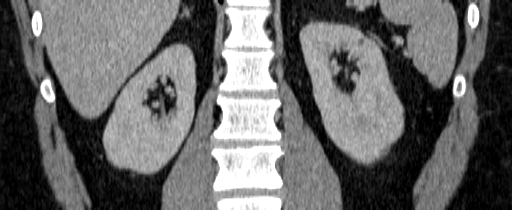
TECHNIQUE: Coronal reformat of a contrast-enhanced CT, soft-tissue window (W 350, L 50).
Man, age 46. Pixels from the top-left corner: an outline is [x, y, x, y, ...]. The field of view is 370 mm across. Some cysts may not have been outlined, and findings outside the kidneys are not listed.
FINDINGS:
1. Right kidney: 103 mm in long axis; outline [170, 44, 186, 44, 194, 58, 196, 84, 193, 118, 179, 149, 155, 173, 138, 173, 130, 168, 112, 165, 107, 159, 103, 136, 119, 93, 131, 78].
2. The picture shows the left kidney, 113 × 59 mm; outline [310, 22, 331, 22, 334, 25, 348, 25, 357, 28, 376, 41, 381, 50, 391, 85, 403, 108, 404, 125, 400, 138, 392, 144, 384, 156, 371, 165, 362, 165, 351, 159, 338, 148, 326, 132, 321, 111, 312, 93, 311, 77, 300, 43, 302, 28].